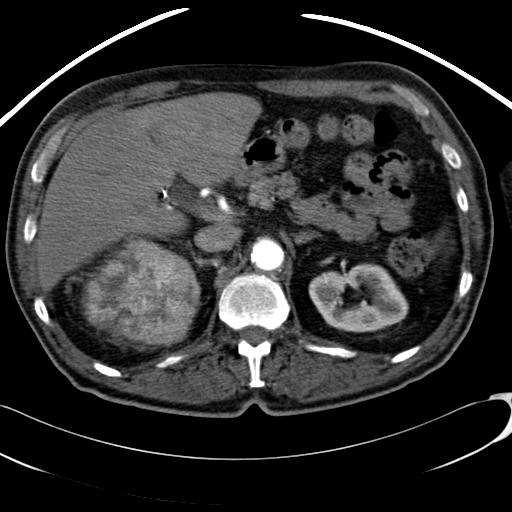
Picture 1: Axial slice of a contrast-enhanced CT (arterial phase), soft-tissue window.
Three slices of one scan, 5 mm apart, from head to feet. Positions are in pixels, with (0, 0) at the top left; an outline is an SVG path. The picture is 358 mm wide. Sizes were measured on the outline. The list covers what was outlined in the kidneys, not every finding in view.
FINDINGS:
1. Tumor in the right kidney: 8.6 cm in long axis; outline M136 237L152 240L182 255L191 264L201 288L200 306L187 336L170 345L133 346L127 340L117 343L105 331L88 324L81 312V293L89 272L99 265L109 248L124 240Z.
2. The left kidney is seen (7.2 × 5.0 cm); outline M369 263L385 268L407 300V314L399 322L369 331H350L331 326L325 322L313 304L309 294V284L322 272L348 271L356 265Z.
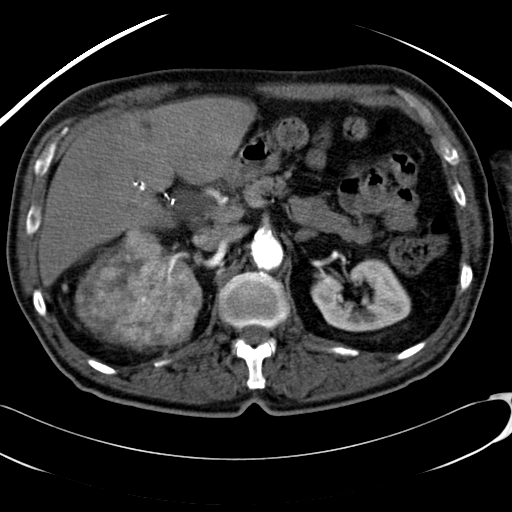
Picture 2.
FINDINGS:
1. Tumor in the right kidney: 9.0 × 8.3 cm; outline M138 230L156 235L165 248L185 254L201 287L202 305L189 339L172 348L159 345L137 350L95 337L76 314L75 295L80 277L100 249L115 244L128 231Z.
2. Left kidney: 7.2 cm in long axis; outline M377 260L392 270L410 299L409 313L401 320L376 329L354 331L329 325L315 306L310 292L315 280L325 273L336 272L342 276L344 272L361 262Z.
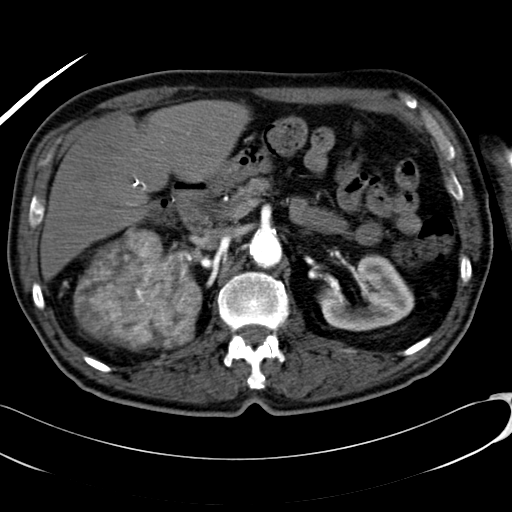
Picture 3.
FINDINGS:
1. Tumor in the right kidney: 9.3 × 8.8 cm; outline M128 228H146L160 237L165 251L185 250L189 252L190 269L201 288V306L194 323L192 340L176 348L149 346L134 351L90 337L77 323L73 297L79 277L83 275L95 249L121 236Z.
2. The picture shows the left kidney, 6.9 × 5.3 cm; outline M368 255L386 258L413 295L412 309L402 319L392 324L365 330H351L330 325L324 318L316 297L327 280L335 278L338 280L351 308L366 306L367 304L361 296L349 269Z.
IMPRESSION: The tumor in the right kidney proved to be clear cell renal cell carcinoma.